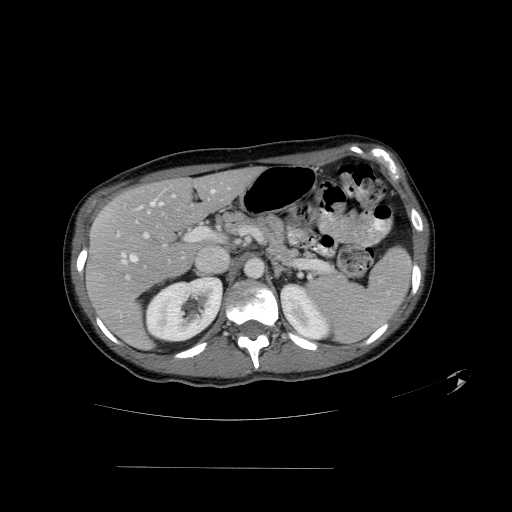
Picture 1: Venous-phase CT, axial slice, soft-tissue window (W 400, L 90).
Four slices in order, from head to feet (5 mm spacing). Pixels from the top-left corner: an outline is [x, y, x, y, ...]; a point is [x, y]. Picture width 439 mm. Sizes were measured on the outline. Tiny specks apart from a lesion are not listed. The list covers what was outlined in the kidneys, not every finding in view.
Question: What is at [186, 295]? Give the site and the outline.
Answer: Right kidney, 76 × 50 mm; outline [197, 278, 219, 278, 222, 286, 219, 309, 204, 330, 179, 341, 168, 341, 151, 335, 146, 326, 145, 313, 151, 298, 159, 290, 172, 283].
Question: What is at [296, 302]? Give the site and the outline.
Answer: Left kidney, 58 mm in long axis, averaging 205 HU; outline [293, 283, 303, 286, 329, 325, 330, 331, 327, 338, 315, 339, 305, 337, 290, 324, 283, 313, 280, 294, 283, 286].
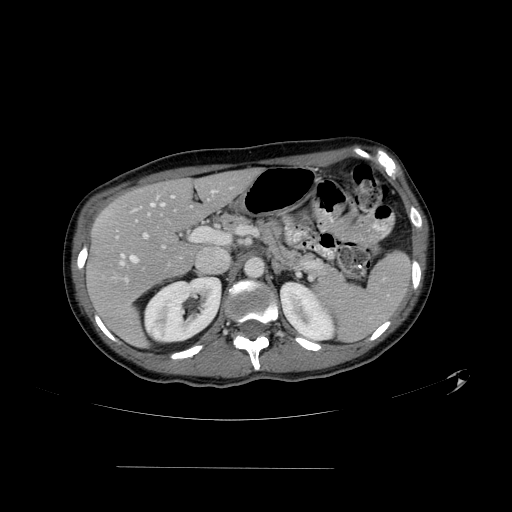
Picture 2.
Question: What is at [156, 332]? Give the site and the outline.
Answer: Edge of the region outlined for the tumor in the right kidney; outline [157, 325, 162, 325, 164, 327, 164, 337, 159, 340, 151, 338, 149, 334, 154, 326].
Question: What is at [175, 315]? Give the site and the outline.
Answer: Right kidney, 78 × 49 mm; outline [211, 276, 219, 278, 221, 291, 218, 310, 204, 330, 191, 338, 172, 342, 158, 341, 165, 337, 165, 326, 162, 324, 154, 326, 148, 334, 144, 325, 144, 310, 151, 297, 170, 283, 188, 282, 197, 277].
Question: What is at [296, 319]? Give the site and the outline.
Answer: Left kidney, 63 × 32 mm, mean 205 HU; outline [283, 283, 300, 283, 310, 288, 331, 316, 334, 326, 332, 338, 323, 340, 308, 338, 290, 324, 283, 313, 280, 297].
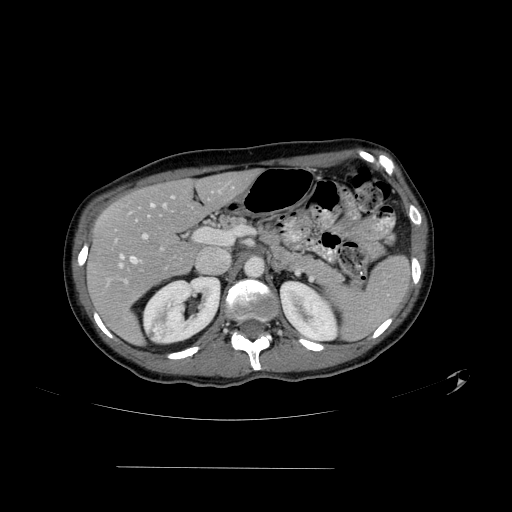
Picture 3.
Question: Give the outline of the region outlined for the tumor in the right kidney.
Answer: Outline [157, 320, 163, 321, 171, 328, 171, 334, 164, 343, 154, 343, 147, 338, 146, 335, 146, 332, 150, 328, 151, 324].
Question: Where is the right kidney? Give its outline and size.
Answer: Outline [198, 276, 218, 278, 218, 307, 212, 320, 189, 338, 164, 344, 171, 334, 172, 329, 164, 321, 155, 320, 144, 332, 144, 307, 166, 284, 180, 279, 189, 282], 78 mm in long axis.
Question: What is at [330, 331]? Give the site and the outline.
Answer: Left kidney, 66 × 36 mm, mean 200 HU; outline [283, 282, 304, 283, 317, 291, 331, 305, 338, 326, 336, 338, 308, 338, 290, 324, 283, 312, 280, 296].
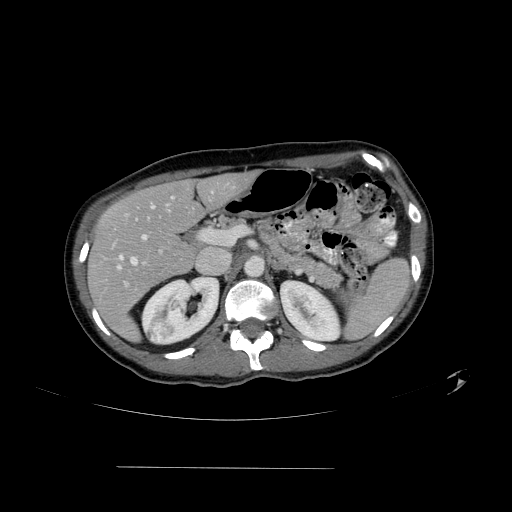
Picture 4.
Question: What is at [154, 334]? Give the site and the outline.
Answer: Region outlined for the tumor in the right kidney; outline [156, 318, 161, 318, 166, 320, 174, 328, 171, 338, 164, 344, 151, 343, 145, 336, 145, 331, 151, 320].
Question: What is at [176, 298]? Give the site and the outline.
Answer: Right kidney, 77 × 50 mm; outline [198, 276, 218, 280, 219, 295, 216, 310, 210, 321, 188, 338, 165, 344, 175, 328, 167, 320, 157, 317, 144, 331, 141, 319, 144, 305, 165, 283, 177, 279, 187, 281].
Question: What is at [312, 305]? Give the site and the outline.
Answer: Left kidney, 68 mm in long axis, about 195 HU; outline [295, 280, 307, 283, 331, 300, 340, 323, 338, 338, 329, 341, 309, 338, 290, 324, 280, 296, 280, 286, 283, 281].
Tissue diagnosis of the tumor in the right kidney: clear cell renal cell carcinoma.